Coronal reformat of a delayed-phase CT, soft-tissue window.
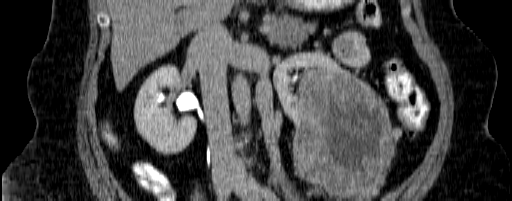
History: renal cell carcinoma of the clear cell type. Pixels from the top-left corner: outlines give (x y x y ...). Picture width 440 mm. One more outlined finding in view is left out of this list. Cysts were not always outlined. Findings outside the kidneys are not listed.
| Finding | Details | Position |
|---|---|---|
| Right kidney | 78 × 52 mm | outline (163 64 173 64 185 79 193 103 193 109 187 112 196 119 193 139 177 153 161 153 138 132 134 120 134 102 141 85) |
| Left kidney | – | outline (296 52 319 52 329 56 339 64 338 66 326 66 320 63 317 66 308 66 303 71 299 70 298 83 295 85 293 91 295 92 297 88 296 98 292 103 291 118 285 115 272 80 276 64) |